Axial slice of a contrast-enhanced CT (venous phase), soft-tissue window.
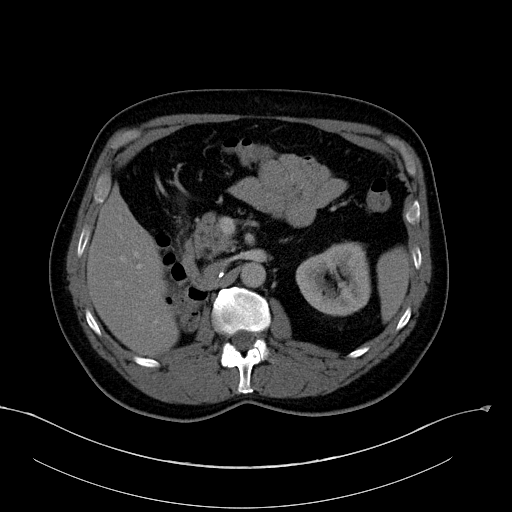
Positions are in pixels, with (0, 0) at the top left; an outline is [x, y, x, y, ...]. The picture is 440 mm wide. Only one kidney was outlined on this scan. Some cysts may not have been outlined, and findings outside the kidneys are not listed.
The left kidney is seen (6.8 cm in long axis); outline [359, 243, 365, 251, 370, 280, 370, 293, 366, 305, 345, 315, 318, 311, 306, 301, 299, 289, 296, 272, 299, 265, 333, 244].